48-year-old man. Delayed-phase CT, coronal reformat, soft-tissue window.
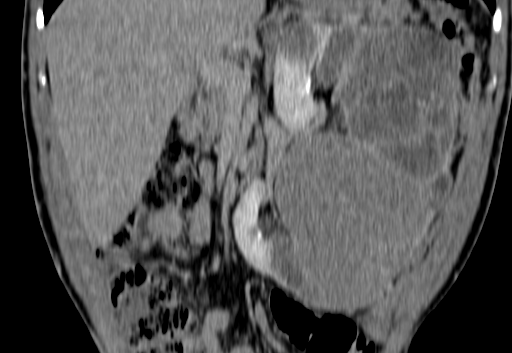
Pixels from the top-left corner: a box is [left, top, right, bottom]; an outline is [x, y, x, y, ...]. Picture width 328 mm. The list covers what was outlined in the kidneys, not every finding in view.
FINDINGS:
1. Left kidney (part 1 of 5): 63 mm in long axis; outline [257, 179, 266, 180, 272, 185, 273, 202, 266, 203, 261, 209, 260, 214, 274, 211, 276, 213, 276, 220, 268, 232, 265, 240, 271, 276, 256, 271, 246, 261, 236, 244, 233, 230, 233, 216, 241, 195, 249, 184].
2. The left kidney (part 2 of 5) is seen (54 mm in long axis); outline [322, 54, 330, 86, 325, 89, 316, 88, 313, 94, 324, 101, 327, 117, 319, 128, 290, 131, 282, 125, 274, 108, 276, 57, 307, 66].
3. The picture shows the left kidney (part 3 of 5), 10 mm in long axis; outline [326, 24, 329, 24, 333, 26, 333, 29, 331, 30, 328, 38, 323, 32, 324, 25].
4. The left kidney (part 4 of 5) is seen; outline [331, 96, 336, 106, 335, 109, 332, 108, 331, 105].
5. Left kidney (part 5 of 5): box [332, 112, 336, 121].
6. A left renal mass is seen (197 × 134 mm); outline [295, 16, 315, 17, 324, 23, 322, 32, 328, 38, 334, 29, 332, 25, 426, 25, 450, 40, 457, 59, 464, 108, 461, 110, 457, 125, 459, 147, 452, 157, 450, 165, 452, 183, 450, 193, 427, 228, 423, 239, 423, 247, 413, 263, 397, 272, 391, 280, 385, 284, 374, 299, 347, 313, 327, 310, 317, 311, 309, 308, 302, 302, 295, 300, 292, 293, 279, 286, 272, 277, 269, 267, 266, 240, 268, 232, 277, 220, 277, 210, 272, 190, 282, 155, 297, 132, 308, 129, 332, 129, 337, 124, 337, 107, 332, 97, 332, 87, 328, 79, 329, 73, 322, 54, 320, 54, 315, 61, 307, 65, 289, 62, 277, 55, 275, 43, 270, 34, 270, 26, 273, 20, 280, 17, 288, 17, 289, 19].
IMPRESSION: The left renal mass proved to be papillary RCC.